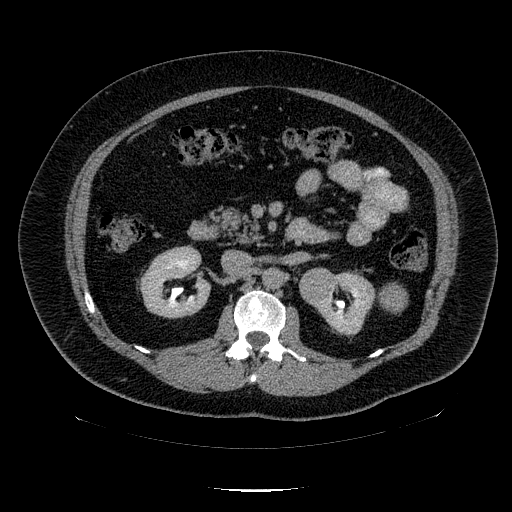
Picture 1: Axial slice of a contrast-enhanced CT, soft-tissue window (W 360, L 60).
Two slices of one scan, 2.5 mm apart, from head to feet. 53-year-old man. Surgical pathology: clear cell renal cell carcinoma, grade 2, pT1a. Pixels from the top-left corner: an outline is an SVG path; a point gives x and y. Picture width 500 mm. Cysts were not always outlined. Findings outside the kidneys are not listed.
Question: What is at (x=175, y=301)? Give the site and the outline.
Answer: Right kidney, 77 mm in long axis; outline M189 245L194 247L201 260L198 269L210 285L205 304L190 316L177 318L158 316L148 311L141 293L140 280L151 260L174 247Z.
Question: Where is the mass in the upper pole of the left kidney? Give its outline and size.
Answer: Outline M321 267L334 274L336 278V287L328 302L312 305L301 297L299 284L303 274L307 270Z, 39 × 36 mm.
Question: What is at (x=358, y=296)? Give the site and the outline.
Answer: Left kidney; outline M346 271L363 276L372 284L375 291L372 306L366 315L361 329L351 336L340 334L332 329L313 306L327 303L332 297L344 300L346 306L349 305L341 290L337 293L333 292L337 283L334 274Z.
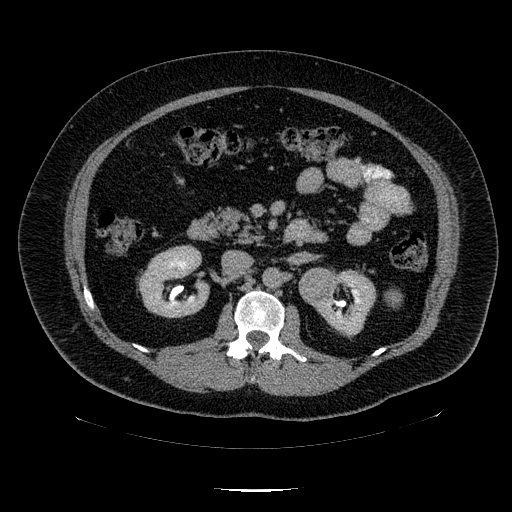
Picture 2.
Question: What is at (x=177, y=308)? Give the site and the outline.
Answer: Right kidney, 78 mm in long axis; outline M189 244L195 247L201 256L200 266L182 279L166 280L163 284L166 287L170 284H183V291L176 297L181 300L184 294L188 295L196 292L194 286L197 277L195 274L203 271L201 279L209 287L204 305L196 312L180 317L169 318L150 312L143 303L138 281L151 258L176 246Z.
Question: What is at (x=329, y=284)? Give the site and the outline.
Answer: Mass in the upper pole of the left kidney, 41 mm in long axis; outline M316 267H323L333 271L336 275L337 285L329 302L313 305L305 302L300 295L299 290V282L302 274L307 270Z.
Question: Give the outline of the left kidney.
Answer: Outline M349 269L357 270L368 277L375 287V301L366 317L363 327L351 337L344 336L330 326L313 306L329 303L333 297L338 300L344 299L348 305L352 302L350 292L348 298L341 285L338 292L335 291L338 281L332 270L338 273Z.